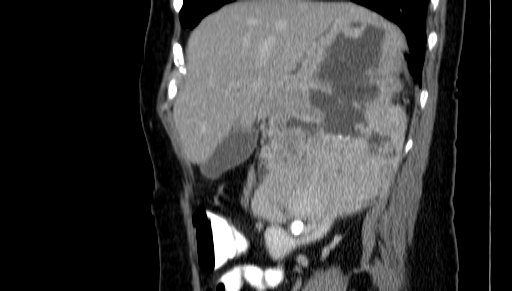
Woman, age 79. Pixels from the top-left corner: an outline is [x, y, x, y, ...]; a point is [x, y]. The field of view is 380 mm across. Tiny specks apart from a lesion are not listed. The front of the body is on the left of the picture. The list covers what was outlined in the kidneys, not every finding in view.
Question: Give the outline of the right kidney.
Answer: Outline [332, 216, 339, 216, 325, 235, 292, 251, 282, 260, 273, 260, 265, 246, 265, 230, 271, 224, 281, 222, 284, 228, 287, 226, 293, 229, 296, 226, 301, 230, 305, 222, 319, 224], averaging 165 HU.
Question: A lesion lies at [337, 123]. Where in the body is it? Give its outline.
Answer: Mass in the right kidney, 15.9 cm in long axis, averaging 95 HU; outline [344, 16, 352, 20, 371, 22, 384, 31, 386, 52, 398, 63, 398, 76, 402, 84, 394, 101, 403, 107, 407, 121, 402, 145, 403, 157, 394, 179, 386, 189, 376, 196, 370, 205, 349, 215, 332, 215, 318, 223, 309, 223, 296, 217, 288, 219, 267, 199, 263, 182, 265, 170, 260, 158, 267, 127, 261, 107, 263, 99, 273, 83, 299, 68, 311, 43, 329, 29, 336, 20].
The mass in the right kidney proved to be renal cell carcinoma of the clear cell type.
Sagittal reformat of a contrast-enhanced CT (delayed phase), soft-tissue window (W 400, L 90).